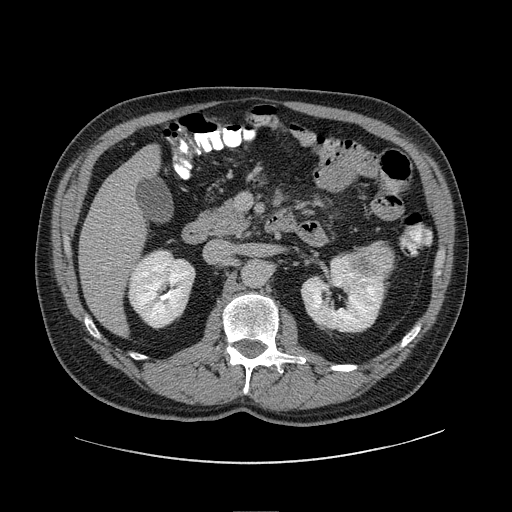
Picture 1: Axial slice of a contrast-enhanced CT (delayed phase), soft-tissue window (W 400, L 50).
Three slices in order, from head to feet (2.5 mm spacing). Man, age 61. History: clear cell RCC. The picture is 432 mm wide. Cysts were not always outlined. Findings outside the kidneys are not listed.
FINDINGS:
1. The right kidney is seen (68 × 54 mm, averaging 155 HU).
2. The left kidney is seen (74 × 68 mm, about 140 HU).
3. Left renal mass: 41 mm in long axis, mean 85 HU.
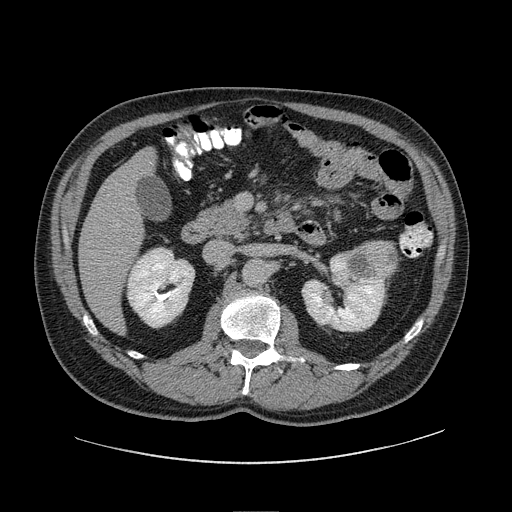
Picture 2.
FINDINGS:
1. Right kidney: 70 mm in long axis, averaging 160 HU.
2. The picture shows the left kidney, mean 140 HU.
3. A left renal mass is seen (48 mm in long axis, about 75 HU).
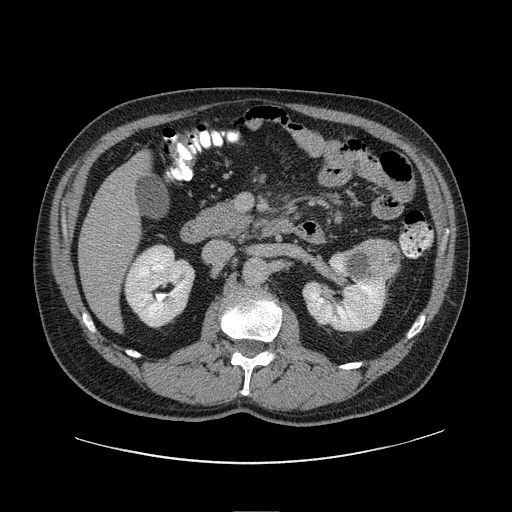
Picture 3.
FINDINGS:
1. The right kidney is seen (71 mm in long axis, about 155 HU).
2. Left kidney.
3. Left renal mass: 49 × 38 mm, mean 70 HU.